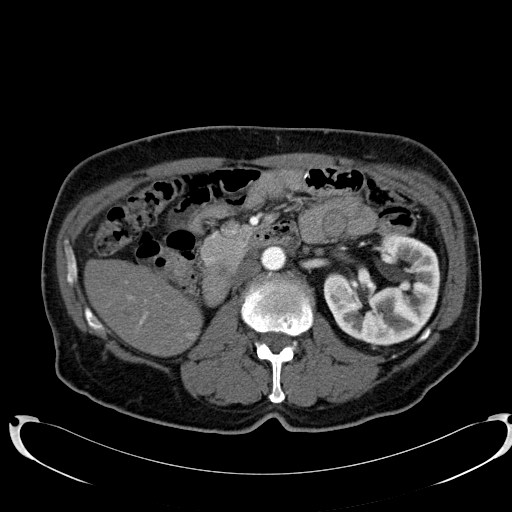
Arterial-phase CT, axial slice, soft-tissue window (W 400, L 90).
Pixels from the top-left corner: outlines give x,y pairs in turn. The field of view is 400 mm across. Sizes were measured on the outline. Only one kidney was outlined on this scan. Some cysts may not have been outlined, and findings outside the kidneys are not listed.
- Left kidney: 96 × 70 mm; outline (389,235,411,237,435,252,438,262,439,287,429,318,415,335,389,345,369,343,349,335,336,323,325,301,325,277,333,273,356,276,367,271,375,283,376,290,396,285,398,282,388,278,379,270,381,243,383,237)